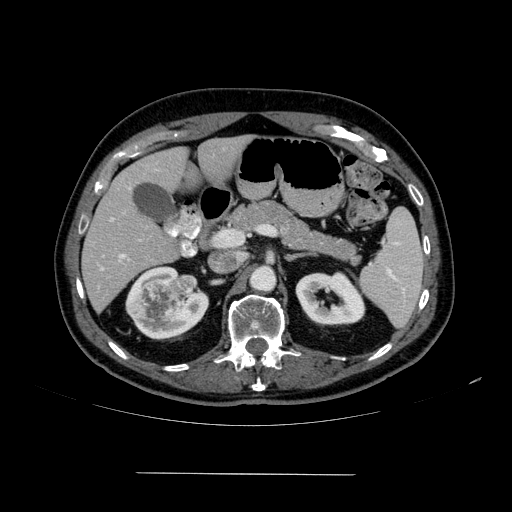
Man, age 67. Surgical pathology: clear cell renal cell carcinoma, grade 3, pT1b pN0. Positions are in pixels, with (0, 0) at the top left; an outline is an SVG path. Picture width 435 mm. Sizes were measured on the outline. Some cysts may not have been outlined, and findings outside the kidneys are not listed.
- Right renal mass: 5.2 × 4.0 cm, mean 125 HU; outline M155 278L174 280L182 288L175 317L164 323L137 320L126 310L132 292Z
- Right kidney: outline M169 267L179 274L189 275L197 288L207 295L208 304L201 320L184 333L155 339L143 334L135 327L125 310V301L132 284L140 275L152 268Z
- Left kidney: 6.3 × 4.6 cm; outline M341 273L362 297L364 313L358 320L350 323L317 322L303 309L296 294V286L305 275Z
Axial slice of a contrast-enhanced CT, soft-tissue window (W 400, L 90).